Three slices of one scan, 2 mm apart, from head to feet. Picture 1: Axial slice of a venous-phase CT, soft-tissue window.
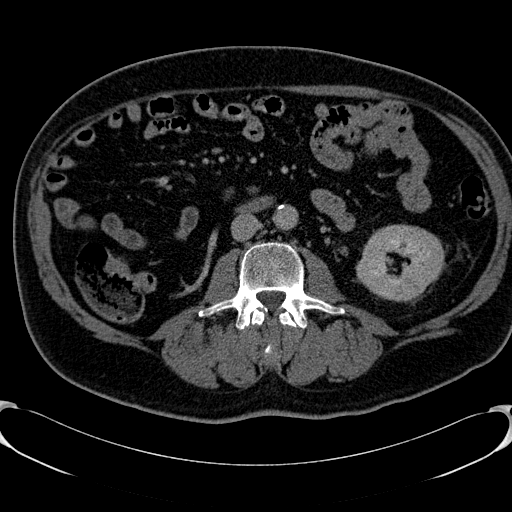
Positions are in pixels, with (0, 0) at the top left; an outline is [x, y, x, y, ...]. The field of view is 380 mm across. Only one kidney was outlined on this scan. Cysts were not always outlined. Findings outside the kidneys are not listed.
The picture shows the left kidney, 68 mm in long axis; outline [391, 224, 413, 225, 434, 234, 444, 250, 444, 266, 438, 278, 419, 296, 409, 301, 379, 297, 357, 277, 356, 266, 368, 239, 376, 229].
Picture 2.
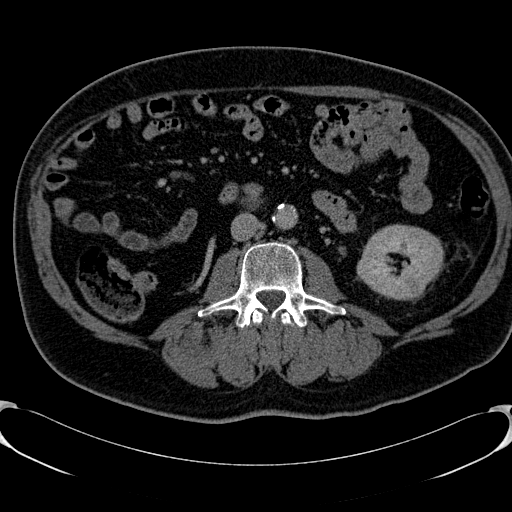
Left kidney: 67 × 58 mm; outline [393, 224, 416, 226, 440, 239, 444, 252, 443, 267, 438, 277, 428, 283, 423, 294, 416, 298, 403, 300, 388, 298, 371, 289, 357, 274, 357, 265, 368, 238, 385, 226]. Mass in the lower pole of the left kidney: 11 × 8 mm; outline [414, 282, 418, 283, 422, 292, 417, 296, 414, 296, 409, 290, 410, 284].
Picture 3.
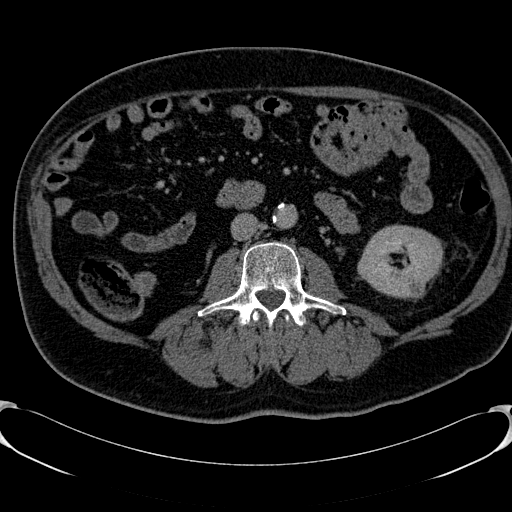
The left kidney is seen (66 × 57 mm); outline [389, 225, 421, 228, 440, 239, 443, 248, 442, 264, 438, 275, 424, 286, 418, 280, 408, 284, 412, 298, 382, 293, 361, 279, 358, 273, 358, 263, 371, 236]. A mass in the lower pole of the left kidney is seen (14 × 12 mm); outline [412, 281, 419, 281, 423, 285, 424, 292, 421, 297, 413, 298, 410, 296, 408, 286].